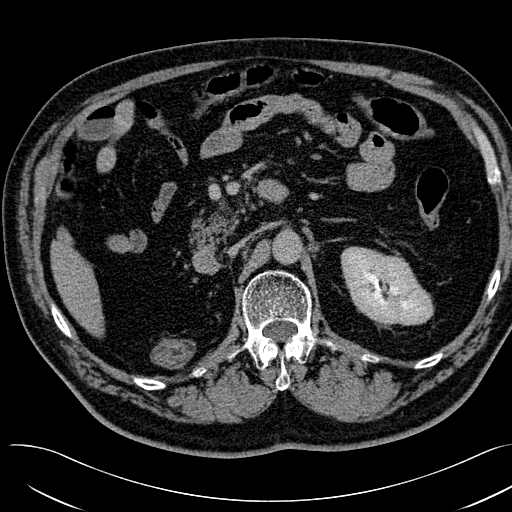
Picture 1: Axial slice of a contrast-enhanced CT (delayed phase), soft-tissue window (W 350, L 50).
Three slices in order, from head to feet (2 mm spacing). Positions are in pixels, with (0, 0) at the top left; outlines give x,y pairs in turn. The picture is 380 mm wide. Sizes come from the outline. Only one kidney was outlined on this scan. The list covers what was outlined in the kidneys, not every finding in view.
FINDINGS: Left kidney: 8.2 cm in long axis; outline (350,247,360,247,403,258,432,299,433,315,417,324,385,325,359,311,343,276,342,253).
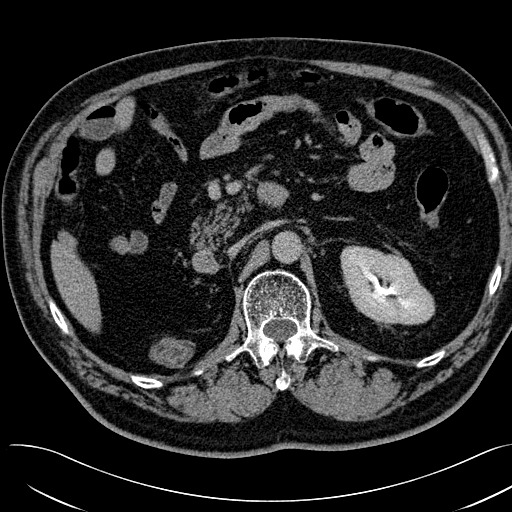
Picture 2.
FINDINGS: The picture shows the left kidney, 8.3 × 5.1 cm; outline (359,246,402,256,409,263,419,283,432,295,435,306,433,315,417,324,383,324,358,311,343,276,341,256,344,249).
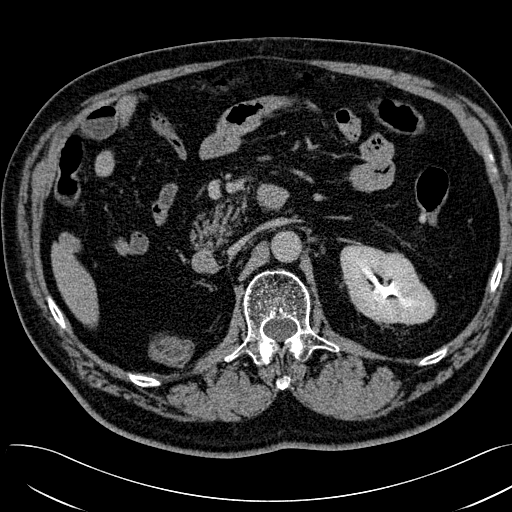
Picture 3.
FINDINGS: The left kidney is seen (8.3 cm in long axis); outline (359,244,385,253,401,254,410,262,419,280,433,295,436,304,434,314,419,323,379,323,359,311,351,300,343,277,340,258,343,248).